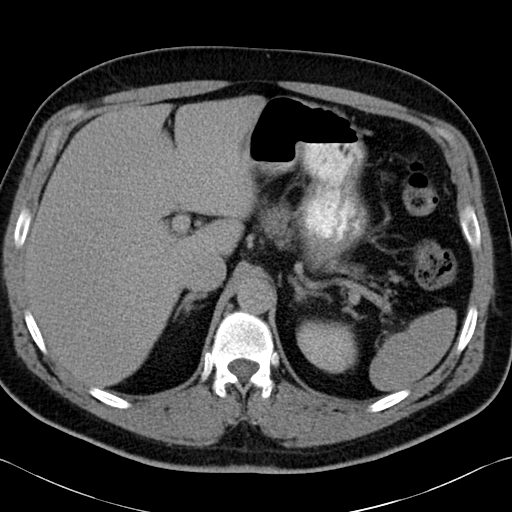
Axial slice of a contrast-enhanced CT (delayed phase), soft-tissue window.
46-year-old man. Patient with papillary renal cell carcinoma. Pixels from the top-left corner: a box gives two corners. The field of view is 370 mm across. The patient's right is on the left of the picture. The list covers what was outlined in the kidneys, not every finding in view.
The left kidney is seen (49 mm in long axis); box x1=296 y1=320 x2=357 y2=373.